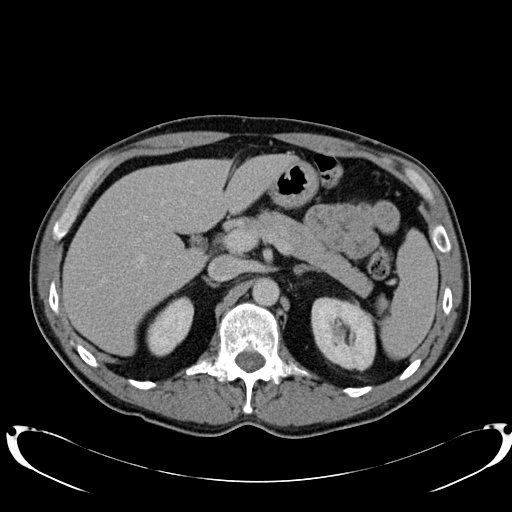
Axial slice of a venous-phase CT, soft-tissue window (W 350, L 50).
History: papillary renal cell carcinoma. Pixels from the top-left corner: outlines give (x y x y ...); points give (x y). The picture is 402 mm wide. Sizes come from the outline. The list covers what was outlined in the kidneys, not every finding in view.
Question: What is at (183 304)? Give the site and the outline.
Answer: Right kidney, 5.3 × 2.9 cm, about 120 HU; outline (186 296 194 310 187 334 172 351 161 356 153 354 146 342 149 324 169 302).
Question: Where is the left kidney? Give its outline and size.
Answer: Outline (332 297 356 303 372 315 375 350 370 367 361 371 346 369 330 362 319 350 310 322 311 307 316 298), 6.8 cm in long axis.